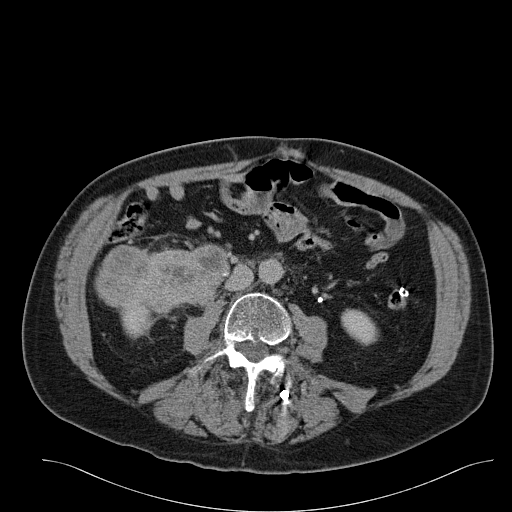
Picture 1: Contrast-enhanced CT (delayed phase), axial slice, soft-tissue window (W 400, L 50).
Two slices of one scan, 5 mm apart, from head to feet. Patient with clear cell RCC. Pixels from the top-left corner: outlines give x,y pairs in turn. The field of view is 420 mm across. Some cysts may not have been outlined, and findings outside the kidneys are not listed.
FINDINGS:
1. Right kidney: 30 mm in long axis, about 80 HU; outline (135,309,144,309,153,314,154,323,151,327,148,335,141,335,134,339,125,335,123,330,120,312).
2. A mass in the right kidney is seen (114 × 57 mm, about 65 HU); outline (204,244,212,244,228,252,229,273,217,288,214,299,205,305,185,303,165,314,155,314,143,308,119,311,105,304,94,288,95,276,102,261,119,245,151,252,165,247,191,251).
3. The left kidney is seen (37 × 24 mm, averaging 90 HU); outline (348,308,358,309,366,313,375,322,378,328,378,340,368,345,363,345,359,344,356,340,347,335,346,331,341,326,340,318,341,314).
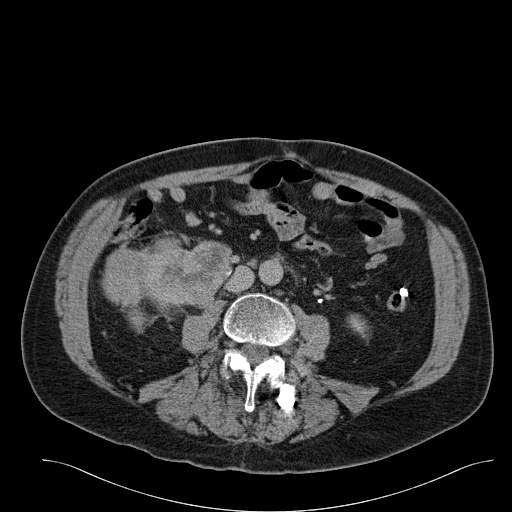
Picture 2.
FINDINGS:
1. Right kidney: 24 × 13 mm, mean 35 HU; outline (124,307,137,307,141,310,144,317,142,330,137,331,131,326,128,319,127,309).
2. A mass in the right kidney is seen (111 × 59 mm, averaging 60 HU); outline (173,238,178,240,183,249,189,251,200,241,211,240,227,245,231,252,229,276,215,293,214,300,205,307,185,304,162,312,146,298,142,299,137,306,123,306,111,302,103,293,101,282,107,257,122,246,139,251,153,245,156,240).
3. The left kidney is seen (25 × 13 mm, averaging 40 HU); outline (357,314,366,320,369,327,367,338,361,337,348,326,347,315).